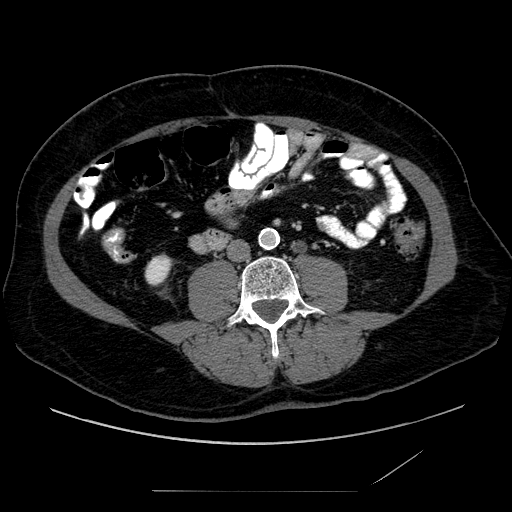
Contrast-enhanced CT, axial slice, soft-tissue window (W 400, L 90).
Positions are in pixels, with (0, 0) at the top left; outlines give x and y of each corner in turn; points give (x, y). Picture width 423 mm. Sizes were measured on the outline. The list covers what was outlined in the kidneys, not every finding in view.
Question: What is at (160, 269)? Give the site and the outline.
Answer: Right kidney, 3.0 cm in long axis, about 165 HU; <outline>165 254 172 259 171 270 167 278 159 286 154 287 150 286 144 279 144 270 146 264 154 256</outline>.